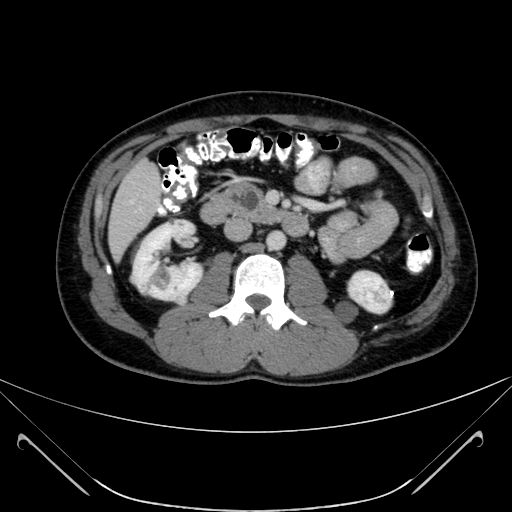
Axial slice of a contrast-enhanced CT (venous phase), soft-tissue window (W 360, L 60).
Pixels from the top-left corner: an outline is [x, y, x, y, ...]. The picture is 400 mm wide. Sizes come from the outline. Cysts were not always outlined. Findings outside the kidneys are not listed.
| Finding | Details | Position |
|---|---|---|
| Right kidney | 6.8 × 5.7 cm | outline [172, 218, 194, 223, 198, 240, 191, 248, 182, 248, 172, 241, 172, 252, 168, 255, 171, 261, 178, 263, 189, 253, 202, 263, 204, 271, 199, 282, 186, 300, 180, 300, 180, 304, 148, 297, 150, 285, 141, 283, 137, 289, 130, 280, 132, 259, 140, 239] |
| Left kidney | 4.0 cm in long axis | outline [361, 270, 372, 271, 386, 280, 394, 293, 392, 304, 388, 311, 376, 314, 367, 311, 349, 299, 347, 287, 349, 278, 355, 272] |